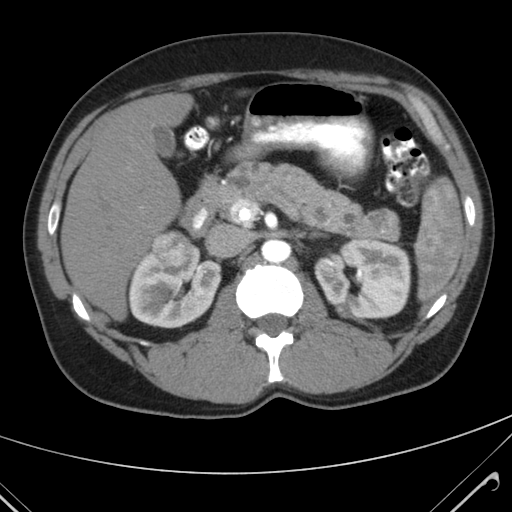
Picture 1: Axial slice of a contrast-enhanced CT (arterial phase), soft-tissue window, mean of 3 thin slices.
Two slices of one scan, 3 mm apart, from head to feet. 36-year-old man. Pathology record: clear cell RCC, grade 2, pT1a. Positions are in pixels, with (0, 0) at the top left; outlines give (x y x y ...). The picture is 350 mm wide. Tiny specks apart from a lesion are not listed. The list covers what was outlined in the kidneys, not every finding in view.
FINDINGS:
1. The picture shows a tumor in the right kidney, 3.0 cm in long axis; outline (171 230 179 231 190 239 194 247 190 262 178 269 163 268 152 255 151 251 154 238).
2. The picture shows the right kidney, 6.9 cm in long axis; outline (195 247 199 250 201 260 212 260 221 268 221 280 211 306 187 324 170 328 141 322 131 311 129 287 138 264 150 251 162 268 178 270 190 262).
3. The left kidney is seen (6.7 cm in long axis); outline (352 240 379 241 403 250 409 266 409 287 403 307 390 316 358 317 351 314 347 304 332 304 316 278 315 265 318 260 335 255 342 246).
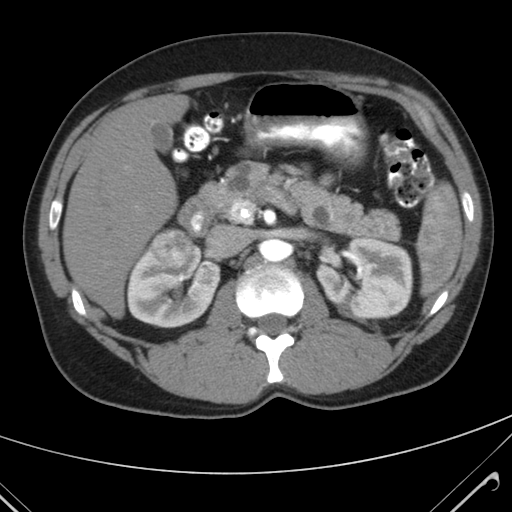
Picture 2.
FINDINGS:
1. A tumor in the right kidney is seen (3.2 cm in long axis); outline (168 228 182 230 191 238 195 246 192 261 187 266 178 270 161 268 150 249 152 239 162 230).
2. Right kidney: 6.9 × 5.9 cm; outline (149 246 152 255 165 270 179 271 187 266 194 256 196 246 201 251 202 259 218 265 219 281 212 300 205 312 192 322 176 327 161 327 143 322 129 311 129 276).
3. The picture shows the left kidney, 6.6 × 5.5 cm; outline (369 238 397 246 407 252 410 262 411 286 408 301 401 311 391 316 355 316 349 305 336 304 326 295 317 276 319 264 339 259 340 264 337 270 357 290 360 284 355 279 356 269 342 256 350 241).